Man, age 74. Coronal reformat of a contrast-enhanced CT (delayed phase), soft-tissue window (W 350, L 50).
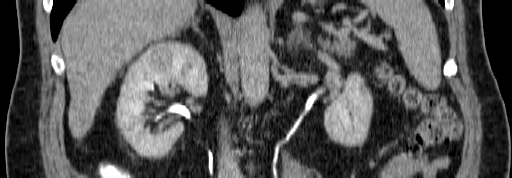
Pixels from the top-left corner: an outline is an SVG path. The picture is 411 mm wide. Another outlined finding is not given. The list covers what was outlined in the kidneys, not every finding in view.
- Tumor in the upper pole of the right kidney: 31 × 27 mm; outline M156 41H168L173 50L175 56L174 67L169 74H160L157 77H155L150 74L145 62L143 61V54L149 45L155 42Z
- Right kidney: outline M169 41H181L190 44L204 60L206 93L187 105L185 101L190 94L182 87L171 99L161 95L155 88L156 99L163 100L166 105L182 103L179 120L184 129L166 155L162 158H147L138 155L123 140L117 127L115 113L121 84L127 68L141 54L142 61L154 77L170 74L176 57Z
- Left kidney: 61 mm in long axis; outline M356 72L370 91L372 114L362 145L345 146L330 139L323 123L324 113L338 82Z
Pathology of the tumor in the upper pole of the right kidney: renal cell carcinoma of the clear cell type.